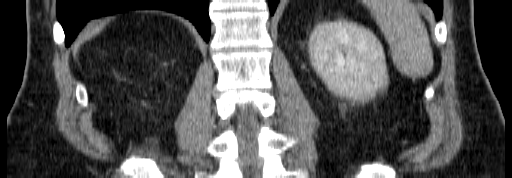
Contrast-enhanced CT (delayed phase), coronal reformat, soft-tissue window (W 350, L 50).
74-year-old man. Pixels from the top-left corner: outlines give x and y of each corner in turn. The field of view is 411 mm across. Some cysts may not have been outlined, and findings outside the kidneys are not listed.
[{"finding": "left kidney", "details": "78 mm in long axis, mean 110 HU", "outline": "<outline>346 19 373 32 381 44 386 63 388 82 384 92 370 102 352 105 327 90 310 64 307 51 309 32 317 22</outline>"}]